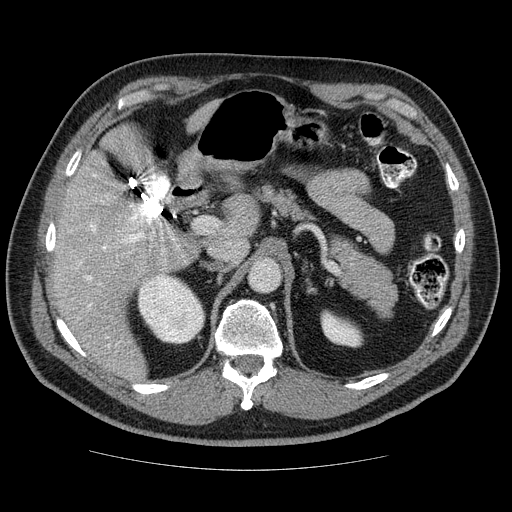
Venous-phase CT, axial slice, soft-tissue window (W 400, L 50).
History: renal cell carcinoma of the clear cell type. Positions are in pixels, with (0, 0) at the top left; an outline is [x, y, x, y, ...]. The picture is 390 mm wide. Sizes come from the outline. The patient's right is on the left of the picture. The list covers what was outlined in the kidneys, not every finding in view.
| Finding | Details | Position |
|---|---|---|
| Right kidney | 58 × 44 mm, mean 170 HU | outline [159, 274, 177, 277, 195, 292, 202, 304, 205, 318, 195, 338, 186, 343, 175, 344, 163, 342, 154, 336, 137, 305, 138, 289, 143, 281] |
| Left kidney | 40 × 22 mm | outline [327, 309, 354, 322, 362, 334, 362, 345, 350, 347, 329, 341, 322, 330, 320, 321, 321, 311] |